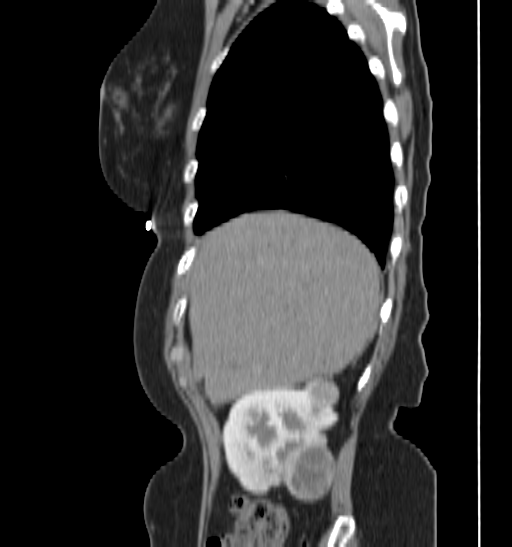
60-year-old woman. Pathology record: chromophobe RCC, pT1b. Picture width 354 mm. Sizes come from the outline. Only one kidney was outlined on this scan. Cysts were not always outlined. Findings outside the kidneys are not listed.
| Finding | Details |
|---|---|
| Right kidney | 8.6 cm in long axis |
| Mass in the right kidney | 4.3 × 3.7 cm, about 45 HU |
Arterial-phase CT, sagittal reformat, soft-tissue window (W 400, L 40).